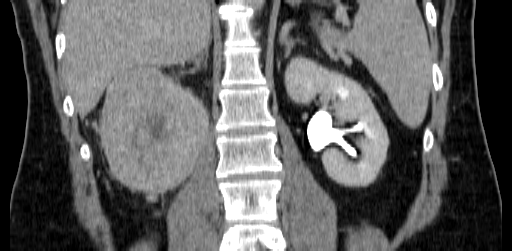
Coronal reformat of a contrast-enhanced CT (delayed phase), soft-tissue window.
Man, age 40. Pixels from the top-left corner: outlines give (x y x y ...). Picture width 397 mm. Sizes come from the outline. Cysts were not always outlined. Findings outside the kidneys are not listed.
The picture shows the region outlined for the mass in the right kidney, outline (142 64 157 68 181 86 189 87 201 101 209 117 208 137 190 175 175 188 157 195 134 192 111 176 98 133 107 87 117 74). The picture shows the left kidney, outline (301 55 330 71 338 71 357 81 368 94 389 139 386 157 376 178 369 185 342 186 326 172 322 159 323 152 326 148 339 146 328 140 326 126 315 114 319 108 314 101 303 105 293 102 287 95 284 71 291 58).
Pathology of the mass in the right kidney: renal cell carcinoma of the clear cell type.